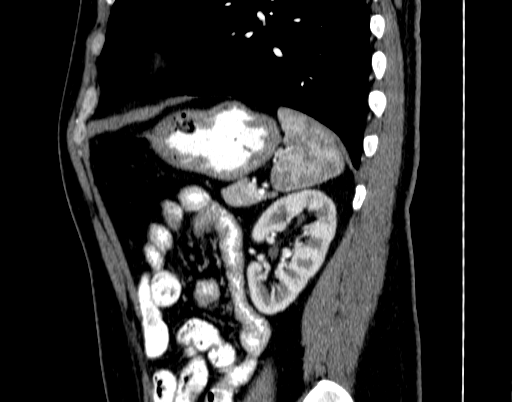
Contrast-enhanced CT (arterial phase), sagittal reformat, soft-tissue window (W 300, L 70).
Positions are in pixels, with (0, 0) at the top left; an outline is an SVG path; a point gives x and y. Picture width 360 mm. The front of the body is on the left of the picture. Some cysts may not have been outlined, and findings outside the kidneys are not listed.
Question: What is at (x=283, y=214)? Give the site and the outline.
Answer: Left kidney; outline M301 190H320L332 200L336 213L335 232L321 265L285 309L276 313H262L252 300L248 286L247 268L251 263H259L265 276L264 283L269 289L272 284L278 282L276 276L277 267L288 262L296 244L304 238L303 233L306 226L316 217L314 212L304 209L291 216L281 231L261 240L254 239L255 224L261 213L277 199Z.